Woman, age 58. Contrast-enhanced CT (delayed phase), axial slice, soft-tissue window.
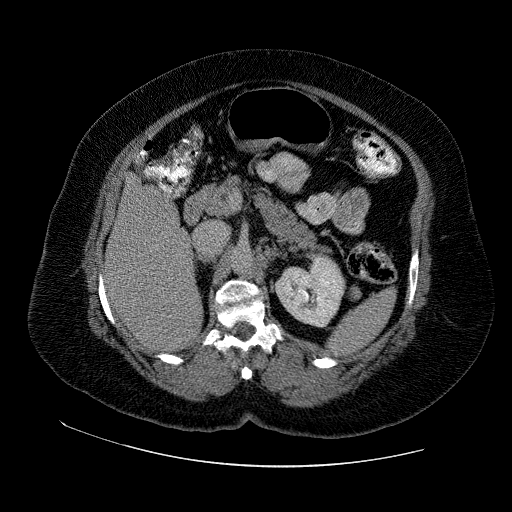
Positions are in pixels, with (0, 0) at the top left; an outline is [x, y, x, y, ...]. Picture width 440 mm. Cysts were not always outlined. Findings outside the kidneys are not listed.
Left kidney: 65 × 61 mm; outline [308, 253, 324, 254, 332, 258, 345, 280, 346, 287, 338, 310, 330, 322, 321, 327, 303, 323, 294, 318, 281, 305, 275, 291, 275, 283, 285, 268, 297, 266, 307, 270, 311, 261, 306, 256].